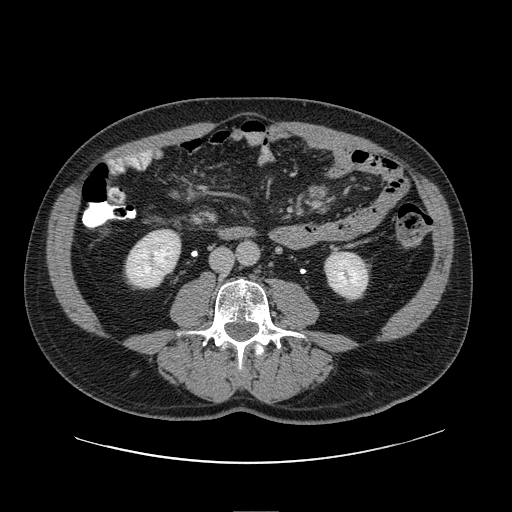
Axial slice of a contrast-enhanced CT (delayed phase), soft-tissue window (W 400, L 50).
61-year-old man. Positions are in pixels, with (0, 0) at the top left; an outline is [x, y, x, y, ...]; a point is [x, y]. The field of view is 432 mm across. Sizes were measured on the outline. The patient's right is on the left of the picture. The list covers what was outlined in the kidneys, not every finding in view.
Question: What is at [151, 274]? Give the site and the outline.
Answer: Right kidney, 6.1 × 3.9 cm, mean 155 HU; outline [162, 228, 177, 233, 180, 240, 179, 258, 162, 283, 149, 289, 134, 289, 125, 283, 125, 260, 142, 236].
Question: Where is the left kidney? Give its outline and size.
Answer: Outline [330, 252, 354, 252, 364, 260, 369, 271, 369, 280, 361, 298, 347, 300, 328, 286, 324, 273, 324, 261], 4.7 × 3.7 cm, mean 150 HU.